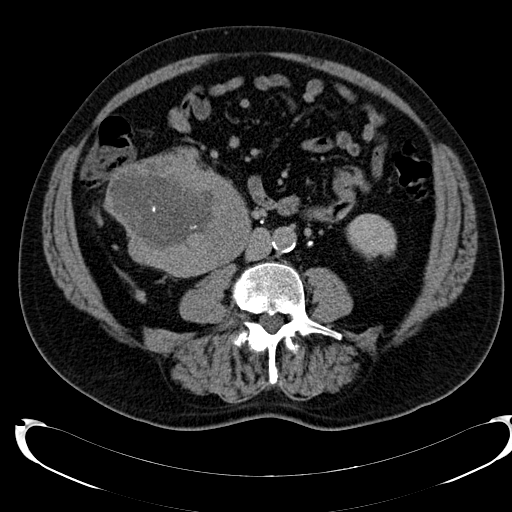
Axial slice of a contrast-enhanced CT (delayed phase), soft-tissue window.
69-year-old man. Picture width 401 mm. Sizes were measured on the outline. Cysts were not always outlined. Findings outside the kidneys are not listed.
- Right renal mass: 120 mm in long axis
- Left kidney: 43 × 35 mm
Pathology of the right renal mass: clear cell renal cell carcinoma.